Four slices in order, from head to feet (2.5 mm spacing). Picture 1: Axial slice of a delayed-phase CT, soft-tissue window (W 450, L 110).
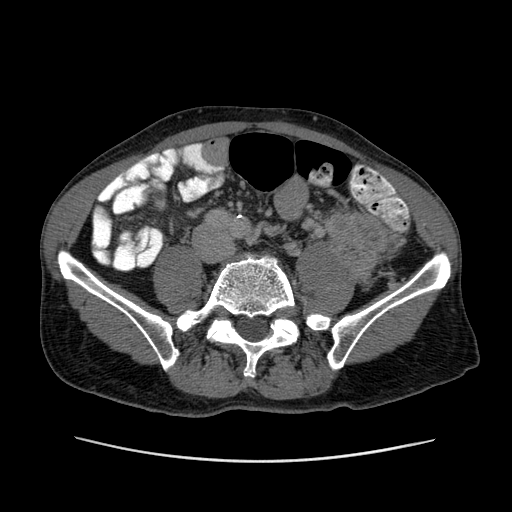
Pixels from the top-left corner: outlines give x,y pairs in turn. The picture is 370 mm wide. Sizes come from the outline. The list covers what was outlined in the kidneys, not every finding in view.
The outer part of the mass in the left kidney is seen (61 × 48 mm); outline (339,207,347,211,352,209,371,215,401,239,398,254,378,265,366,285,352,281,329,249,325,222,333,208).
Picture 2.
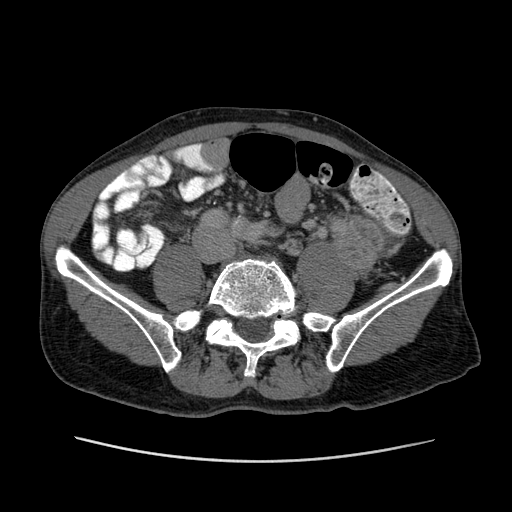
The picture shows the edge of the mass in the left kidney, 51 × 39 mm; outline (359,214,374,220,384,230,390,242,365,277,354,276,337,256,331,243,329,221,331,216).
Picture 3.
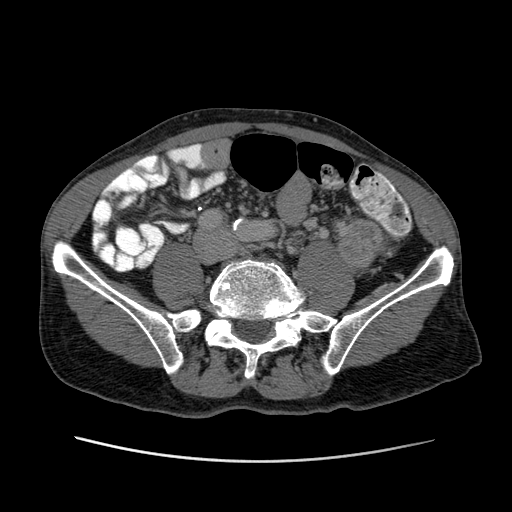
Outer part of the mass in the left kidney: 45 × 36 mm; outline (362,218,374,221,381,229,385,247,366,272,353,272,340,258,333,229,335,219).
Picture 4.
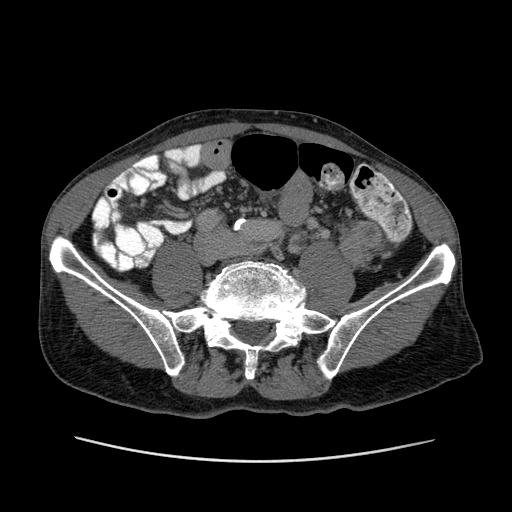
The outer part of the mass in the left kidney is seen (39 × 33 mm); outline (362,220,374,223,380,230,382,244,367,268,363,270,354,269,340,253,337,245,338,223).